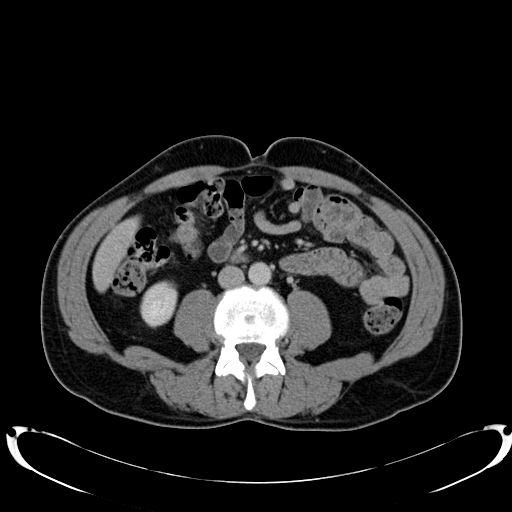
Picture 1: Axial slice of a venous-phase CT, soft-tissue window (W 350, L 50).
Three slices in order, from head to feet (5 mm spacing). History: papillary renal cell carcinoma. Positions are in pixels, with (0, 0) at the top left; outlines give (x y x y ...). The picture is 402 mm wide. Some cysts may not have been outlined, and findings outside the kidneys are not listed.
- Right kidney: 40 × 29 mm, mean 125 HU; outline (162 281 172 282 177 291 177 300 174 312 165 323 157 327 150 327 142 319 139 308 142 296 147 288)
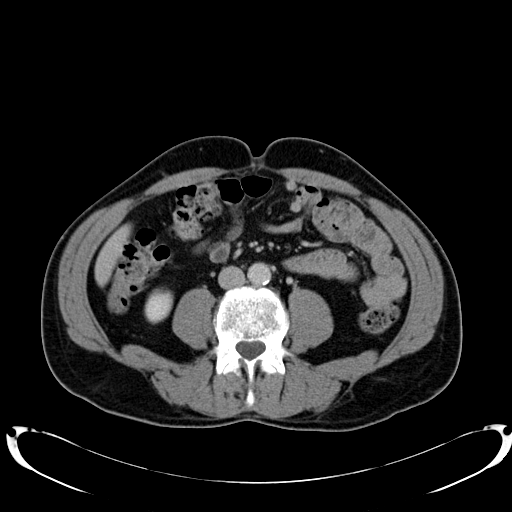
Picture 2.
- Right kidney: 30 × 21 mm; outline (156 288 166 288 171 290 173 294 172 307 166 318 153 324 146 320 144 315 144 306 146 299 152 289)
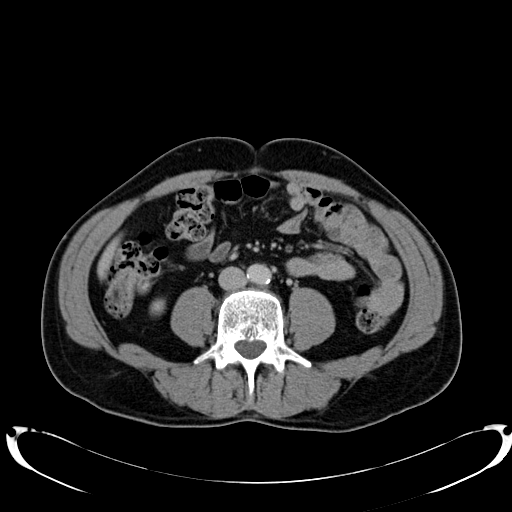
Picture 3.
- Right kidney: 15 × 11 mm, about 50 HU; outline (158 298 164 299 164 310 159 314 151 314 150 306 152 301)